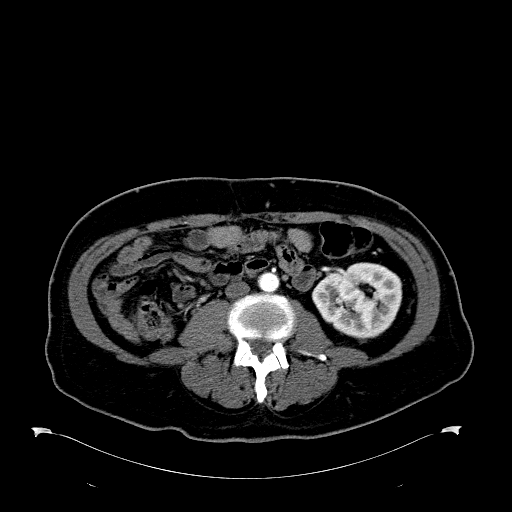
Picture 1: Contrast-enhanced CT (arterial phase), axial slice, soft-tissue window (W 300, L 70).
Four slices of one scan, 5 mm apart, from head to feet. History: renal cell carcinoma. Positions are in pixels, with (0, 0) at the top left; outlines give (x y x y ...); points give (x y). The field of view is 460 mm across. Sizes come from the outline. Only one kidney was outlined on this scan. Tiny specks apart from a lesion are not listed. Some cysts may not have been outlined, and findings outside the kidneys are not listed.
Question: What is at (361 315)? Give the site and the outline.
Answer: Left kidney, 82 × 69 mm; outline (360 262 384 266 394 272 401 282 401 300 391 324 378 335 366 338 347 335 337 330 322 318 312 299 312 291 327 275 341 272 349 266).
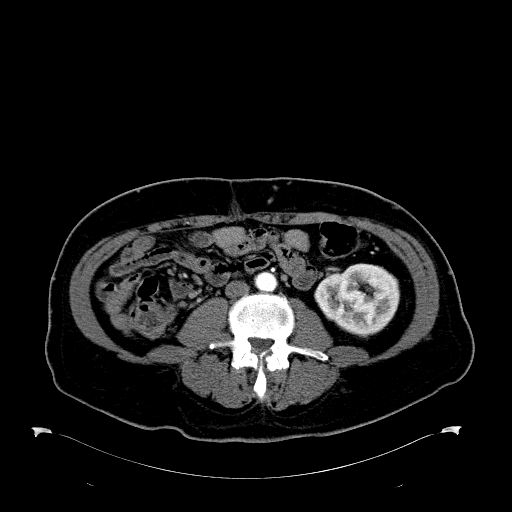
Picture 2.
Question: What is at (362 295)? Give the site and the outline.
Answer: Left kidney, 77 × 65 mm; outline (360 263 385 269 396 277 399 289 398 304 391 320 381 330 364 336 343 330 327 319 314 296 316 287 326 276).
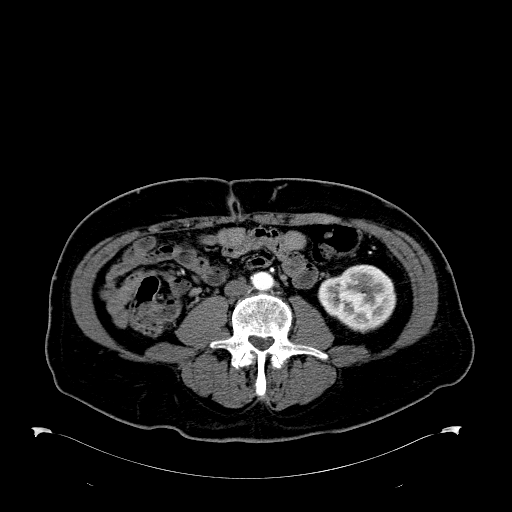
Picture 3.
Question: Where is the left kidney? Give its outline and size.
Answer: Outline (358 265 374 266 391 279 396 295 391 315 382 325 365 332 352 330 329 315 317 295 323 281), 72 × 61 mm.
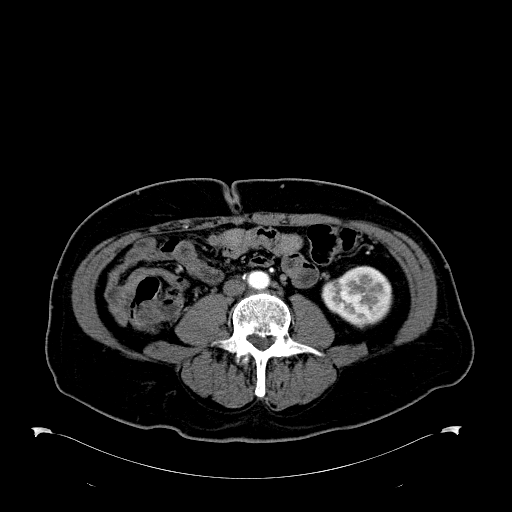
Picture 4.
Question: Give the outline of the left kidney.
Answer: Outline (370 266 386 276 389 282 391 304 381 320 358 327 330 311 321 297 321 291 326 282 352 268), 65 × 56 mm.